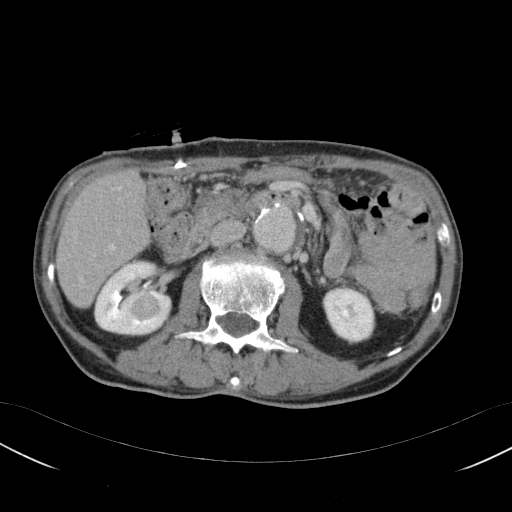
Picture 1: Axial slice of a contrast-enhanced CT, soft-tissue window (W 400, L 50).
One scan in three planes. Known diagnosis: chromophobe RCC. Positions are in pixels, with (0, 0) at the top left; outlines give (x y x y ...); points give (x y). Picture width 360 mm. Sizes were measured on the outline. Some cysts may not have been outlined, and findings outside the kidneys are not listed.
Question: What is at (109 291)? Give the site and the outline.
Answer: Right kidney, 6.0 × 5.0 cm; outline (135 260 155 263 165 285 166 293 171 301 169 315 155 331 142 335 118 334 103 330 95 320 94 308 97 296 108 279).
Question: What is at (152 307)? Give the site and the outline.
Answer: Region outlined for the mass in the middle part of the right kidney; outline (142 292 149 292 154 294 158 300 159 310 158 314 149 319 141 321 132 318 129 313 130 299 136 294).
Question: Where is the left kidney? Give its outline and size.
Answer: Outline (335 288 349 288 366 295 374 315 374 327 369 338 351 342 333 332 327 321 322 303 326 291), 4.4 cm in long axis.
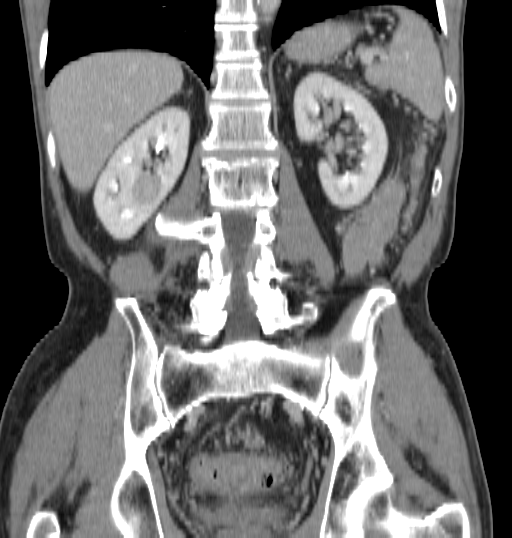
Picture 2: Contrast-enhanced CT, coronal reformat, soft-tissue window (W 400, L 50).
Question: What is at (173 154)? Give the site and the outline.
Answer: Right kidney; outline (163 107 181 107 188 112 190 121 185 164 171 191 137 233 120 242 104 229 95 212 93 197 97 180 117 145 133 129).
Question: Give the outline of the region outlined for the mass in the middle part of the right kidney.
Answer: Outline (138 175 156 175 158 176 160 180 160 187 158 194 154 200 148 204 139 204 136 203 129 195 129 190 131 184 136 176).
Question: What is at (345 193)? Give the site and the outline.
Answer: Left kidney, 10.0 cm in long axis; outline (308 73 328 73 357 90 368 99 385 128 387 153 379 178 362 203 352 208 339 208 328 199 317 170 319 159 324 156 319 146 308 144 296 135 293 94 296 86).
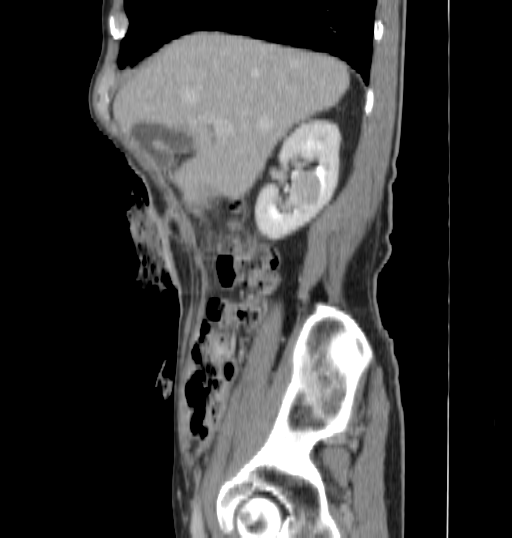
Picture 3: Sagittal reformat of a contrast-enhanced CT, soft-tissue window.
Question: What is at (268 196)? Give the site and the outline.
Answer: Right kidney, 9.4 cm in long axis; outline (308 120 331 120 337 125 341 139 338 178 329 203 305 225 286 237 266 237 257 229 255 206 260 188 271 181 280 146 293 129).
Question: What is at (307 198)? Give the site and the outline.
Answer: Region outlined for the mass in the middle part of the right kidney; outline (314 175 317 176 320 185 320 190 318 199 315 203 304 204 295 199 292 189 293 180 296 176).